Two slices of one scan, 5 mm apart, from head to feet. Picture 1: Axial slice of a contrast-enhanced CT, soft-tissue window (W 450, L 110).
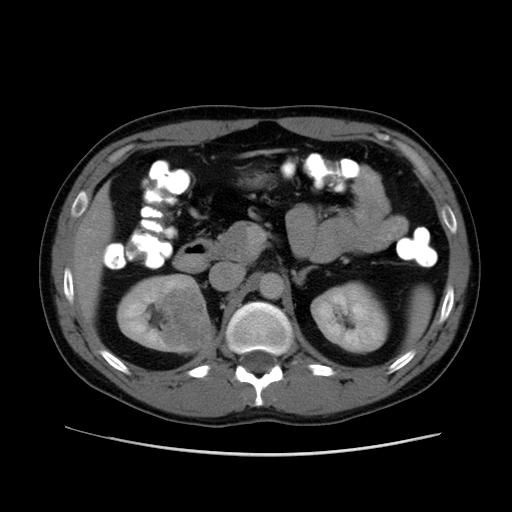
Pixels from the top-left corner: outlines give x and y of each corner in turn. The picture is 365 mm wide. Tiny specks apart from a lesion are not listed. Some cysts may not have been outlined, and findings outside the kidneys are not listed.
The picture shows the right kidney, <outline>182 274 193 278 202 295 186 287 171 289 163 298 160 309 163 319 161 336 164 343 177 352 143 346 126 337 119 328 116 314 121 298 130 286 145 278</outline>. Mass in the upper pole of the right kidney: 49 mm in long axis; <outline>188 288 200 293 209 320 215 327 213 338 194 354 180 354 163 340 164 319 161 308 167 292 174 289</outline>. Left kidney: 60 × 49 mm; <outline>349 281 363 282 374 291 387 313 389 328 385 341 378 348 364 354 355 354 329 342 311 316 310 304 312 299 330 287</outline>.
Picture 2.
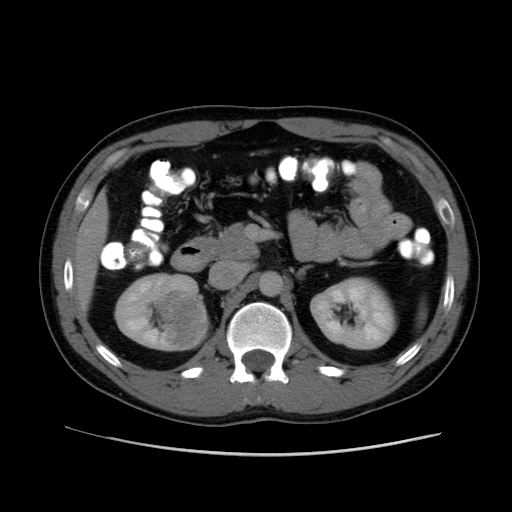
Right kidney: <outline>157 272 181 274 196 280 202 300 198 295 175 289 167 292 158 307 165 340 180 350 166 351 146 347 126 337 119 330 114 316 115 307 121 293 131 283</outline>. The picture shows a mass in the upper pole of the right kidney, 45 × 33 mm; <outline>178 290 198 296 204 305 209 331 207 338 195 348 181 350 166 340 159 308 170 291</outline>. The left kidney is seen (65 mm in long axis); <outline>369 278 385 291 395 311 397 325 381 346 365 350 351 349 324 337 311 316 309 304 311 298 345 279</outline>.
Tissue diagnosis of the mass in the upper pole of the right kidney: clear cell renal cell carcinoma.